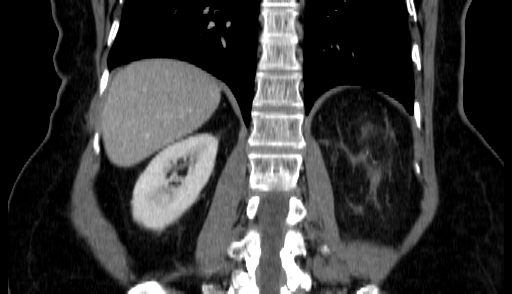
Coronal reformat of a contrast-enhanced CT, soft-tissue window (W 400, L 90).
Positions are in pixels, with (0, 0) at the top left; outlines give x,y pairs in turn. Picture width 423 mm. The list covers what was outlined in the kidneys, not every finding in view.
The picture shows a tumor in the middle part of the right kidney, 17 mm in long axis, averaging 155 HU; outline (158,191,168,191,172,195,172,202,167,208,159,208,153,202,153,198). The picture shows the right kidney, outline (196,133,209,133,217,137,218,147,212,172,192,206,160,232,145,229,136,223,131,210,133,188,138,176,154,155,166,146).
The tumor in the middle part of the right kidney proved to be clear cell renal cell carcinoma.